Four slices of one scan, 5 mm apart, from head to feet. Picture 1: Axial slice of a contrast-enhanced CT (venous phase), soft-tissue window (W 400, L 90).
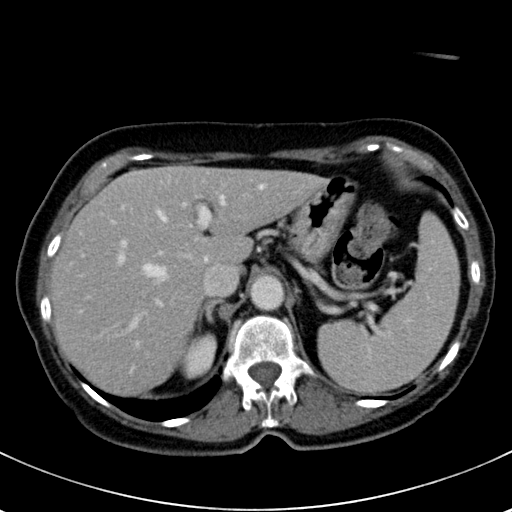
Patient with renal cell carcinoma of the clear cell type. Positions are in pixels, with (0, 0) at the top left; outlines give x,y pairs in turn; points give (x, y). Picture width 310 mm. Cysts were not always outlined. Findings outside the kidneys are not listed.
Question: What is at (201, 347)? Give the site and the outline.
Answer: Right kidney, 3.1 × 1.8 cm, mean 155 HU; outline (204,334,212,334,216,341,216,348,211,367,205,374,195,378,187,378,182,372,181,365,189,344,193,339).
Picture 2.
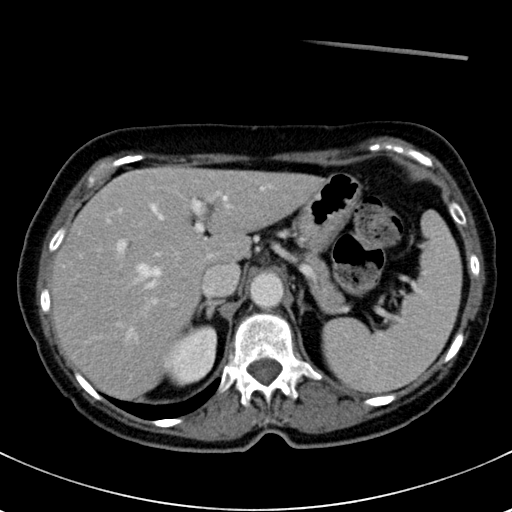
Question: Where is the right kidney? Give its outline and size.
Answer: Outline (202,326,212,327,216,332,217,340,216,352,211,369,203,378,195,382,182,385,173,383,168,378,163,365,163,359,168,350,178,338,192,328), 4.2 × 2.7 cm, mean 180 HU.
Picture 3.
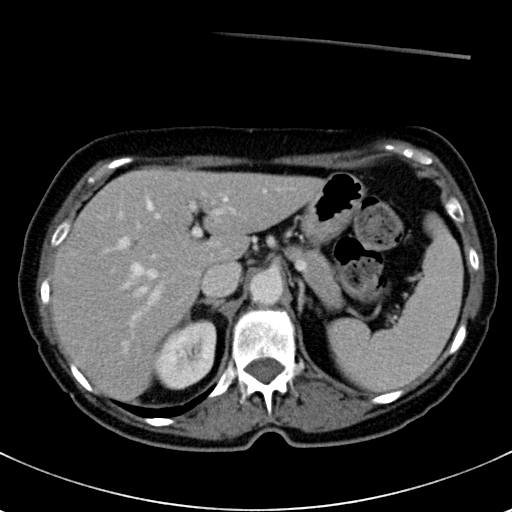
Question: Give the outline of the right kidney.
Answer: Outline (205,319,212,322,216,331,216,345,211,368,201,379,185,388,165,387,158,380,153,366,163,341,172,331,189,322), 4.9 cm in long axis, averaging 180 HU.
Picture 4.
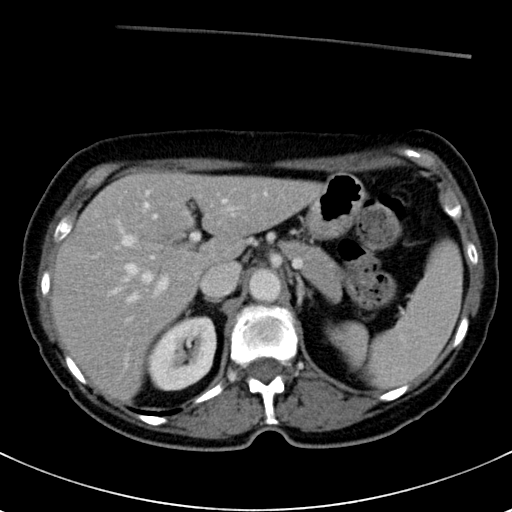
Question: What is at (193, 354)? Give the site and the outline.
Answer: Right kidney, 5.3 cm in long axis; outline (206,317,211,319,216,334,216,348,208,373,185,388,166,390,156,387,149,373,149,355,162,334,182,319).